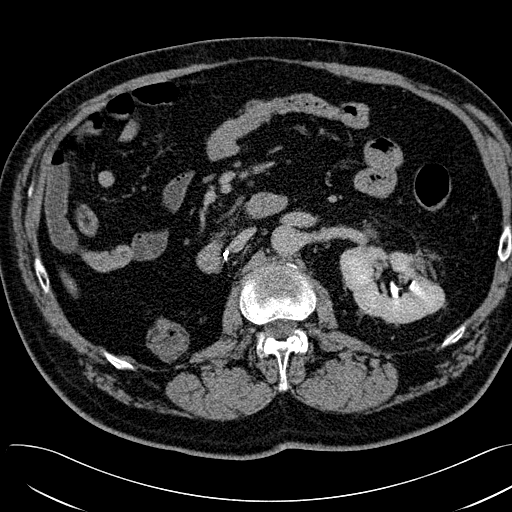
Picture 1: Axial slice of a delayed-phase CT, soft-tissue window.
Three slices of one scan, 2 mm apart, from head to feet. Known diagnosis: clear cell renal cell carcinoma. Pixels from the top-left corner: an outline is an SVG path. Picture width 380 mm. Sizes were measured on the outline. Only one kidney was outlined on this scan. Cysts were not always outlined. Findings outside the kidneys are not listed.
- Left kidney: 85 mm in long axis; outline M362 244L381 247L387 254L400 252L413 255L408 262L409 268L442 287L445 295L444 306L418 319L397 324L362 312L352 291L344 283L340 267L342 254Z
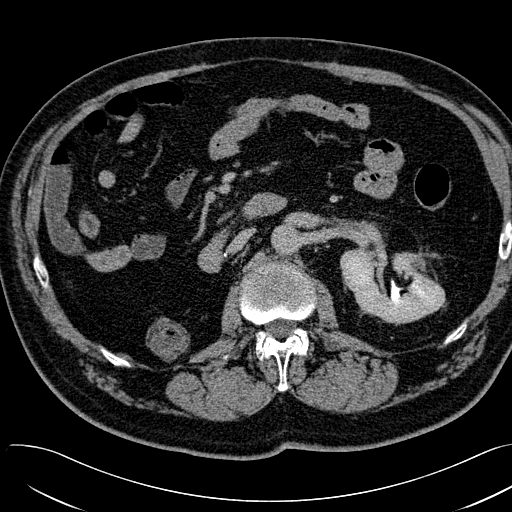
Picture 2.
- Left kidney: 84 mm in long axis; outline M376 244L384 245L387 256L382 275L385 291L389 294L390 281L392 279L402 288V294L411 279H404L393 270L392 257L403 252L420 254L411 261V268L437 281L445 292V303L432 313L397 324L363 312L353 291L344 283L341 258L347 251L361 245H368L372 250Z
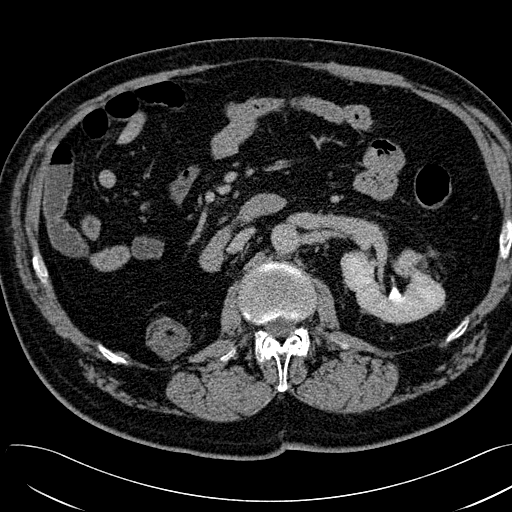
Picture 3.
- Left kidney: 84 × 56 mm; outline M374 244L385 245L387 258L382 281L387 295L391 289V277L401 293L410 281L395 273L391 259L405 250L420 254L423 257L412 262L411 267L441 283L445 292V302L436 311L415 320L400 323L385 321L362 311L354 292L344 282L341 259L345 253L359 249L362 246H369L374 256Z